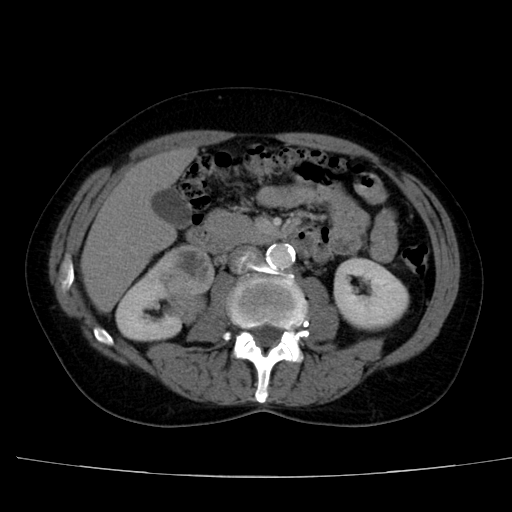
Picture 1: Contrast-enhanced CT, axial slice, soft-tissue window.
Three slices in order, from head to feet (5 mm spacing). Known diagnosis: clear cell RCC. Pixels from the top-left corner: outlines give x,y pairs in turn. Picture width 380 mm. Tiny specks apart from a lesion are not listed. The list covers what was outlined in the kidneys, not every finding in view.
| Finding | Details | Position |
|---|---|---|
| Right kidney | – | outline (157,262,156,276,165,292,171,312,185,324,175,336,165,340,144,342,128,339,121,335,115,323,117,304,125,291) |
| Region outlined for the tumor in the right kidney | – | outline (182,244,197,247,207,253,213,269,212,281,204,294,204,309,189,324,171,312,157,275,158,261,166,251) |
| Left kidney | 62 mm in long axis | outline (351,258,365,258,381,265,397,276,407,288,409,295,408,308,404,316,391,326,373,331,358,329,348,324,340,314,333,294,335,272,341,262) |
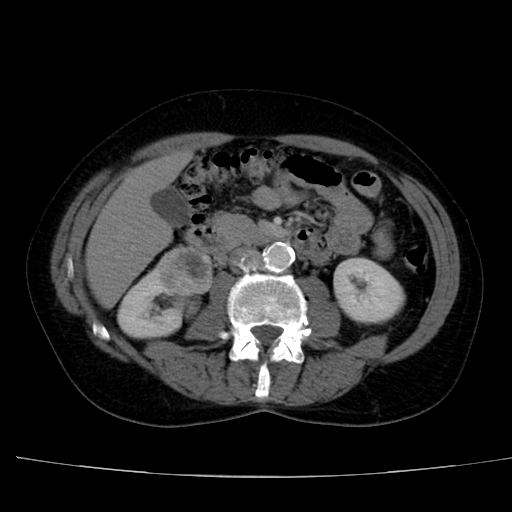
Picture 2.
| Finding | Details | Position |
|---|---|---|
| Right kidney | 58 mm in long axis | outline (157,264,160,283,173,297,175,305,186,318,183,319,178,331,168,336,148,339,129,337,121,332,117,324,118,305,127,289) |
| Region outlined for the tumor in the right kidney | – | outline (180,245,207,254,212,269,210,285,199,296,197,312,188,318,175,305,173,297,161,284,157,267,165,252) |
| Left kidney | 59 × 46 mm | outline (354,257,367,258,377,262,397,278,403,287,406,297,403,309,396,316,379,324,361,324,353,321,340,309,334,293,333,276,336,267,342,261) |
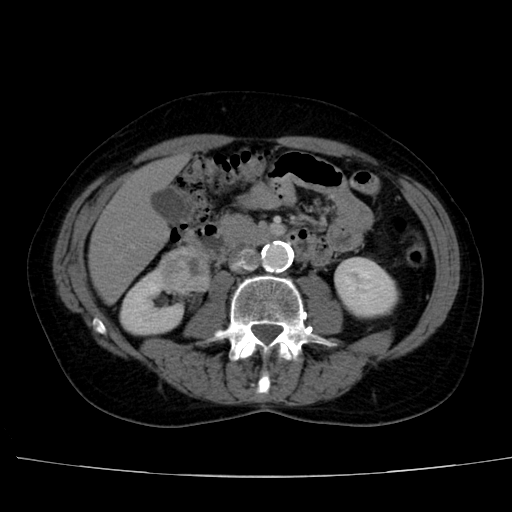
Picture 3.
| Finding | Details | Position |
|---|---|---|
| Right kidney | – | outline (158,264,164,287,184,295,196,292,185,302,180,323,168,332,146,336,134,335,124,331,119,322,119,311,125,293) |
| Region outlined for the tumor in the right kidney | – | outline (183,246,191,247,204,255,209,264,207,288,202,292,184,294,165,287,158,267,162,255) |
| Left kidney | 54 × 42 mm | outline (364,257,385,269,396,282,400,294,391,314,361,319,345,310,334,282,335,270,342,260) |